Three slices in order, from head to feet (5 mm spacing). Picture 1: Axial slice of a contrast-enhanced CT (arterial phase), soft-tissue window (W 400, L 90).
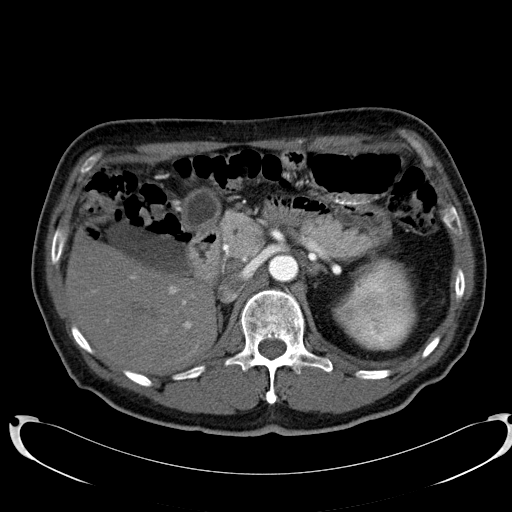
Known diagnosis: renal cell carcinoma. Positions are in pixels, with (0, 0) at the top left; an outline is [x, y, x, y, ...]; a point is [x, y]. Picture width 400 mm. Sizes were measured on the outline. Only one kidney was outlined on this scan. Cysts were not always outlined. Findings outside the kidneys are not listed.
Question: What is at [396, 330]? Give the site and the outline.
Answer: Left kidney, 67 × 53 mm, averaging 125 HU; outline [360, 279, 369, 279, 385, 290, 392, 300, 396, 299, 398, 293, 403, 293, 412, 302, 417, 316, 416, 322, 407, 339, 398, 347, 374, 350, 361, 347, 333, 318, 332, 307].
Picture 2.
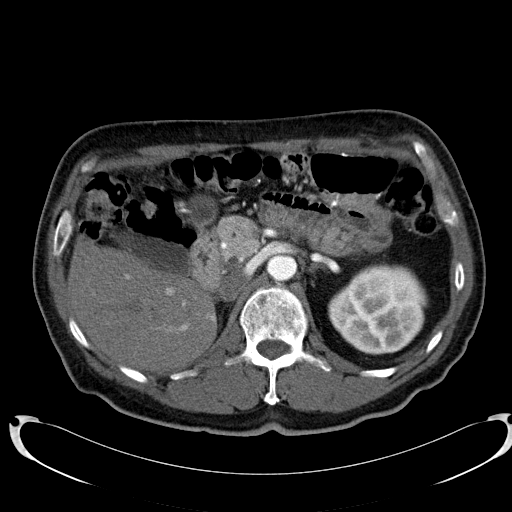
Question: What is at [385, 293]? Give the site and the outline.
Answer: Left kidney, 80 × 70 mm; outline [373, 265, 398, 265, 409, 268, 420, 281, 427, 297, 427, 304, 423, 309, 423, 323, 411, 342, 396, 351, 376, 354, 364, 352, 349, 344, 330, 322, 327, 313, 329, 300, 348, 283, 351, 276].
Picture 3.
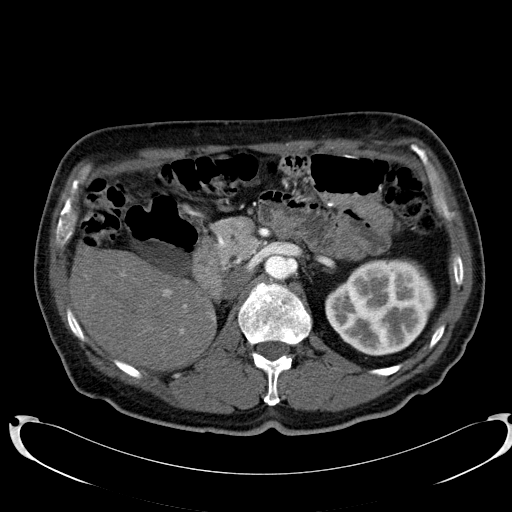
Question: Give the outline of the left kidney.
Answer: Outline [400, 258, 417, 262, 430, 278, 436, 294, 435, 305, 420, 335, 408, 346, 380, 355, 367, 354, 344, 342, 326, 318, 326, 295, 345, 281, 352, 270, 366, 262], 89 × 74 mm.